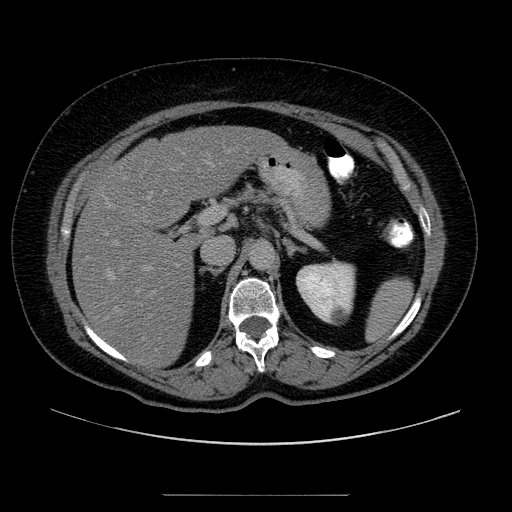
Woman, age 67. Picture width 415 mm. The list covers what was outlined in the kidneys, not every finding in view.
Left kidney: 55 × 51 mm. The edge of the cyst in the upper pole of the left kidney is seen (16 × 14 mm).
Contrast-enhanced CT (delayed phase), axial slice, soft-tissue window.